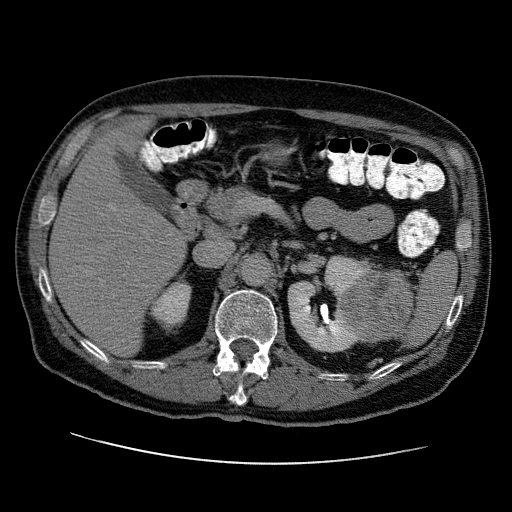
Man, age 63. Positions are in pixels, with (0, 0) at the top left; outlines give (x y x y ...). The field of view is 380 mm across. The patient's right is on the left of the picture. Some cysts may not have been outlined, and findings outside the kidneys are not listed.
FINDINGS:
1. The picture shows the right kidney, 3.9 × 2.7 cm, mean 145 HU; outline (184 281 191 288 186 316 182 322 170 330 166 330 151 315 151 307 154 300 165 288 175 282).
2. The picture shows the left kidney, averaging 170 HU; outline (344 256 361 261 368 266 340 291 335 302 340 319 358 342 343 351 317 351 300 338 291 323 288 288 295 282 310 280 315 275 322 281 324 265 328 259).
3. The picture shows a tumor in the left kidney, 6.1 × 5.5 cm, mean 85 HU; outline (369 267 376 270 397 269 406 277 413 294 408 321 395 338 374 344 358 341 339 317 336 303 340 292).
IMPRESSION: The tumor in the left kidney proved to be clear cell RCC.
Contrast-enhanced CT (delayed phase), axial slice, soft-tissue window (W 450, L 110).